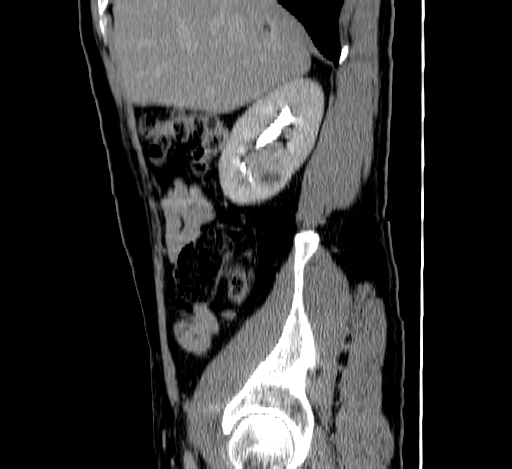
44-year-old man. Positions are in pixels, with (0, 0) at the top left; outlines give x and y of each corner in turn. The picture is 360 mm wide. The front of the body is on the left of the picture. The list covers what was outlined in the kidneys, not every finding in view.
A tumor in the lower pole of the right kidney is seen (3.1 × 2.8 cm, about 80 HU); <outline>261 149 274 149 279 152 284 153 287 165 283 179 271 187 268 184 256 183 247 170 246 158 248 153 255 153</outline>. The right kidney is seen; <outline>290 78 315 79 323 93 323 113 316 141 304 162 282 190 258 205 238 205 230 201 222 191 218 164 235 121 255 100</outline>.
The tumor in the lower pole of the right kidney proved to be renal cell carcinoma of the clear cell type.
Delayed-phase CT, sagittal reformat, soft-tissue window (W 300, L 70).